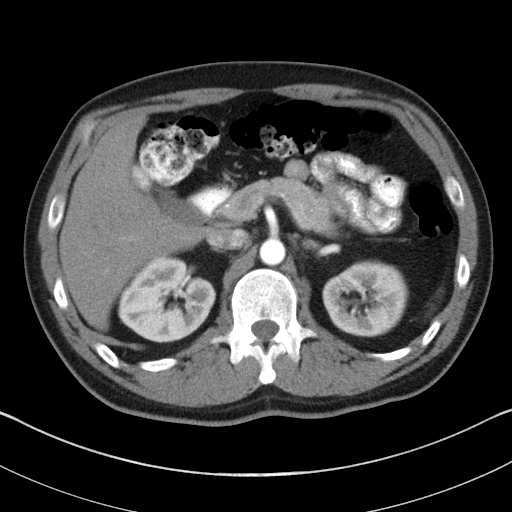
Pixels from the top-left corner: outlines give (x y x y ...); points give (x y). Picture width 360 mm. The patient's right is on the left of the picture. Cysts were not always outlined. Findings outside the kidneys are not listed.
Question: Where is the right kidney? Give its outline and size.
Answer: Outline (158 257 181 259 193 268 193 275 211 283 215 294 207 317 194 332 176 340 160 342 135 333 120 320 117 310 119 296 135 272), 70 × 60 mm, about 125 HU.
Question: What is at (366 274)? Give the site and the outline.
Answer: Left kidney, 60 × 54 mm; outline (360 261 378 261 396 267 402 275 407 290 405 306 397 323 386 332 371 336 356 335 340 330 328 315 322 298 322 290 327 279).
Arterial-phase CT, axial slice, soft-tissue window (W 400, L 50).